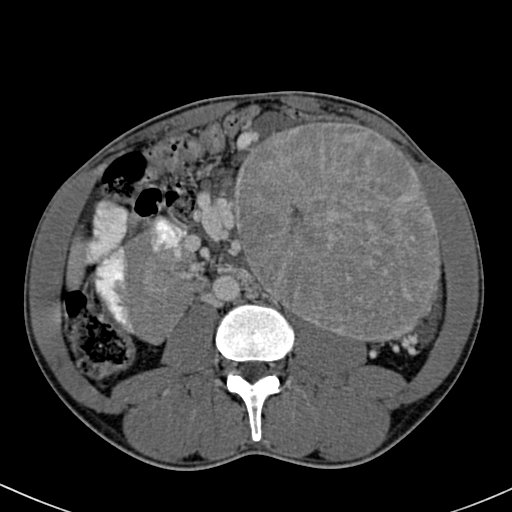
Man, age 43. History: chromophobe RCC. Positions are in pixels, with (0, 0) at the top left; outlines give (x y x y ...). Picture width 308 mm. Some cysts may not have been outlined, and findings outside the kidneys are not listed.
The picture shows the region outlined for the mass in the left kidney, outline (305 123 353 123 378 132 403 151 432 213 438 234 439 288 432 308 413 331 382 342 366 342 314 326 270 298 250 271 237 230 237 177 245 157 255 144 274 132).
Axial slice of a contrast-enhanced CT, soft-tissue window (W 450, L 110).